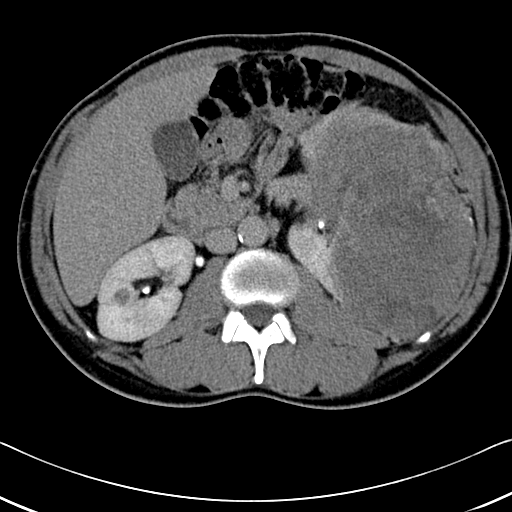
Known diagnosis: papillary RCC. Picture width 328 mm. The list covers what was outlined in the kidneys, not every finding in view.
FINDINGS:
1. The right kidney is seen (8.3 × 5.2 cm, averaging 125 HU).
2. The picture shows the left kidney, 4.7 × 2.6 cm, about 120 HU.
3. A tumor in the left kidney is seen (15.8 cm in long axis, about 50 HU).
Axial slice of a delayed-phase CT, soft-tissue window (W 300, L 70).